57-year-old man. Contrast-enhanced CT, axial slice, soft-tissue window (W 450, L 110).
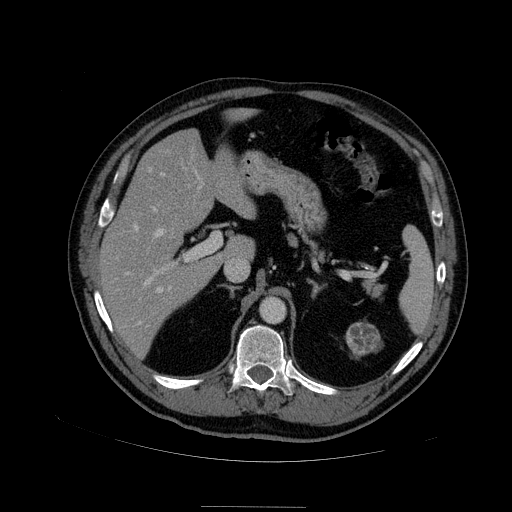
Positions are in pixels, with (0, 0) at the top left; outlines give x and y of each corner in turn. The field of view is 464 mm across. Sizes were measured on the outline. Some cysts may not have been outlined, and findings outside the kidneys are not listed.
The picture shows a left renal mass, 37 mm in long axis, averaging 65 HU; <outline>358 320 363 320 372 324 377 329 383 346 377 352 368 352 358 357 354 355 345 342 345 335 348 326</outline>.
Pathology of the left renal mass: clear cell RCC.